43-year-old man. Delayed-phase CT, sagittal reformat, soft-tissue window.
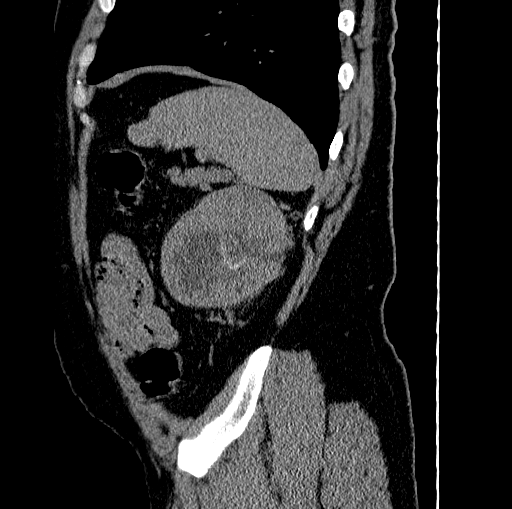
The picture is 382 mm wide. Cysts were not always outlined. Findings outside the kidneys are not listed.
- Tumor in the left kidney: 105 × 82 mm
Tissue diagnosis of the tumor in the left kidney: clear cell RCC.